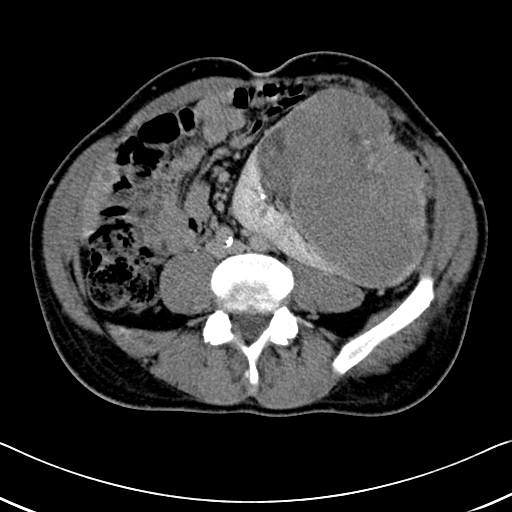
TECHNIQUE: Delayed-phase CT, axial slice, soft-tissue window (W 300, L 70).
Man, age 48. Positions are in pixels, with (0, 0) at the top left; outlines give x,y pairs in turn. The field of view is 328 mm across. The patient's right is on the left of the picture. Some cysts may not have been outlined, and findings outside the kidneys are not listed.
FINDINGS:
1. The picture shows the left kidney, averaging 125 HU; outline (256,145,256,164,263,185,280,203,286,206,296,231,311,252,319,257,328,269,328,272,290,258,259,236,249,232,235,218,232,210,233,193,242,167).
2. The picture shows a tumor in the left kidney, 136 × 93 mm, about 60 HU; outline (330,85,340,85,374,99,388,116,391,138,413,152,425,174,426,245,415,271,395,286,365,287,329,272,319,257,311,252,296,230,286,206,274,198,262,183,257,164,257,145,264,131,286,115,296,104).
IMPRESSION: The tumor in the left kidney proved to be papillary renal cell carcinoma.